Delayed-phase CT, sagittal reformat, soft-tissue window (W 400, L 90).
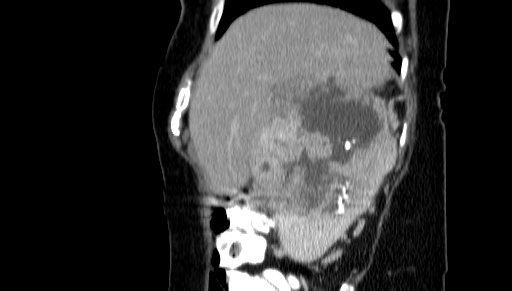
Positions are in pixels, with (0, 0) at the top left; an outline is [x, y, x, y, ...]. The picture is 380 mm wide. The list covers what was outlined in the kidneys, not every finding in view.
- Right renal mass: 11.7 × 10.1 cm, mean 95 HU; outline [327, 77, 368, 95, 376, 104, 380, 105, 395, 141, 396, 156, 392, 169, 379, 187, 354, 189, 344, 185, 328, 211, 313, 215, 292, 213, 276, 217, 258, 203, 250, 191, 250, 152, 263, 128, 276, 114, 278, 95, 291, 83]
- Right kidney: mean 180 HU; outline [344, 186, 354, 190, 378, 188, 366, 212, 313, 262, 306, 264, 295, 262, 282, 250, 277, 236, 279, 216, 292, 214, 312, 216, 327, 211]
The right renal mass proved to be clear cell RCC.